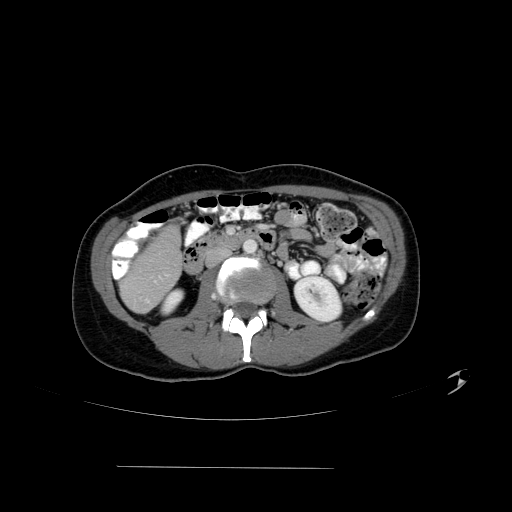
Picture 1: Axial slice of a contrast-enhanced CT (venous phase), soft-tissue window.
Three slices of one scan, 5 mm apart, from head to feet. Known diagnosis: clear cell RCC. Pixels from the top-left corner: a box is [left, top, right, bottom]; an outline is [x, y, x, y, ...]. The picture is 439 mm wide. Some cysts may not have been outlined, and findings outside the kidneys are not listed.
The right kidney is seen; outline [176, 288, 184, 290, 184, 297, 177, 309, 170, 315, 160, 315, 159, 307, 168, 293]. The picture shows the left kidney, 48 × 35 mm; outline [308, 276, 322, 276, 330, 280, 338, 292, 342, 305, 340, 316, 331, 321, 323, 322, 308, 315, 300, 308, 294, 296, 295, 283].
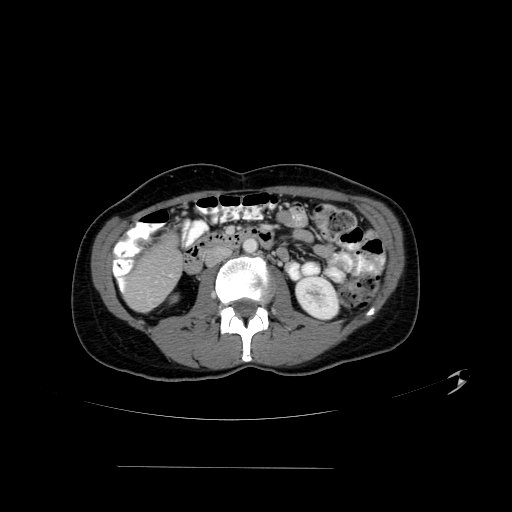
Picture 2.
The right kidney is seen (12 × 7 mm); box [169, 293, 178, 304]. Left kidney: 45 mm in long axis; outline [320, 276, 331, 282, 338, 299, 339, 308, 337, 316, 329, 319, 320, 319, 305, 312, 298, 303, 295, 294, 297, 282, 304, 277].
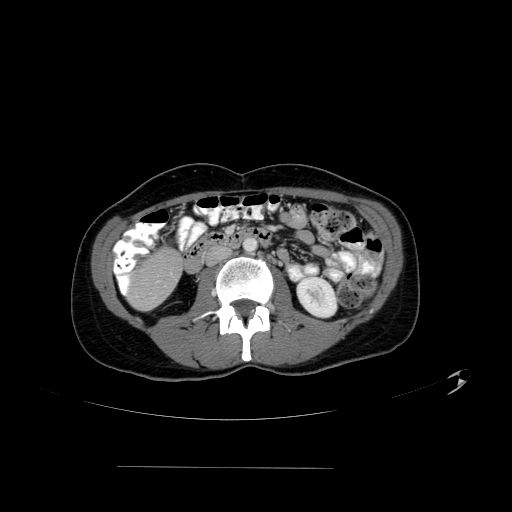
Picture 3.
The picture shows the left kidney, 41 × 30 mm; outline [316, 276, 331, 284, 336, 297, 337, 308, 331, 317, 317, 317, 304, 309, 297, 297, 297, 285, 306, 277].